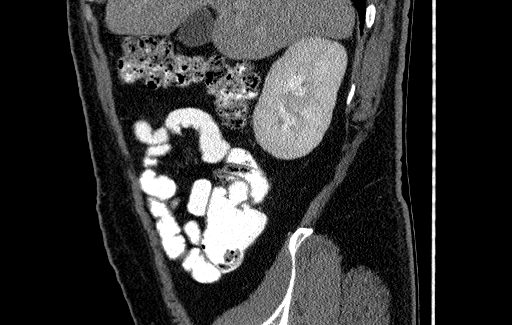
Delayed-phase CT, sagittal reformat, soft-tissue window (W 450, L 110).
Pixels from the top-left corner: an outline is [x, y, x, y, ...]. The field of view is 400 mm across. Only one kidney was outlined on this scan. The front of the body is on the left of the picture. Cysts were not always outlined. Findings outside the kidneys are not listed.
Right kidney: 103 mm in long axis; outline [319, 36, 339, 42, 346, 51, 347, 63, 322, 139, 302, 156, 291, 159, 277, 158, 259, 145, 252, 125, 252, 114, 266, 75, 288, 46, 302, 38].